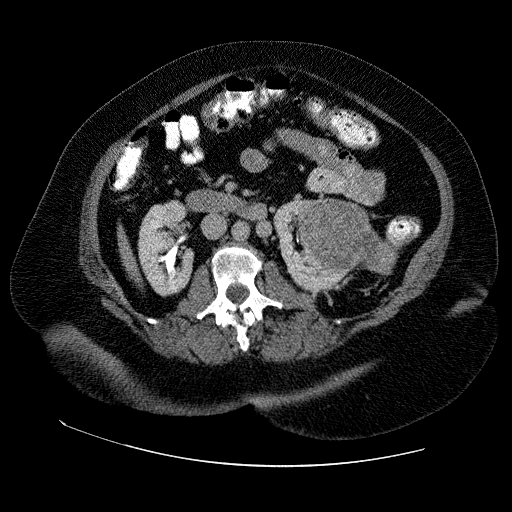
Picture 1: Delayed-phase CT, axial slice, soft-tissue window.
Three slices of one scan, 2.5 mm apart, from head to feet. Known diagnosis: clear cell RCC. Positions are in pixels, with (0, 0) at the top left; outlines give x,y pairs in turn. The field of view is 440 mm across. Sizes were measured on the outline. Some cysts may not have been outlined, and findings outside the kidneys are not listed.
| Finding | Details | Position |
|---|---|---|
| Right kidney | 83 × 49 mm | outline (176,201,182,203,186,211,182,220,187,224,187,238,183,243,193,251,192,270,187,284,181,291,162,296,154,291,141,268,138,252,139,231,143,218,152,206) |
| Left kidney | – | outline (295,200,311,200,299,212,297,228,291,232,292,240,294,241,297,231,299,242,294,248,303,250,310,263,325,271,346,273,331,289,315,293,307,291,295,284,287,271,278,247,279,240,273,222,277,210,285,203) |
| Left renal mass | 95 × 63 mm | outline (326,198,355,203,364,208,372,229,381,239,390,244,396,253,391,272,381,274,358,265,347,272,340,273,325,270,311,263,303,250,297,231,299,211,308,203) |
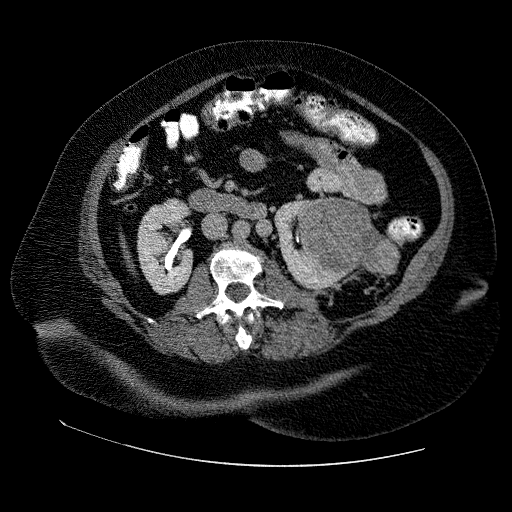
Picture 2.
| Finding | Details | Position |
|---|---|---|
| Right kidney | 84 × 49 mm | outline (173,198,186,203,190,211,185,218,189,236,185,244,192,251,192,264,188,279,181,289,160,294,153,289,141,270,137,233,142,217,151,206) |
| Left kidney | – | outline (309,200,297,215,296,232,299,242,295,247,318,270,345,276,331,286,317,290,307,288,296,282,287,269,278,245,274,220,278,208,285,203) |
| Left renal mass | 98 × 68 mm | outline (328,196,341,197,365,205,374,228,391,240,399,251,400,256,395,273,382,276,356,268,346,275,339,275,319,270,304,257,297,232,300,210,312,200) |
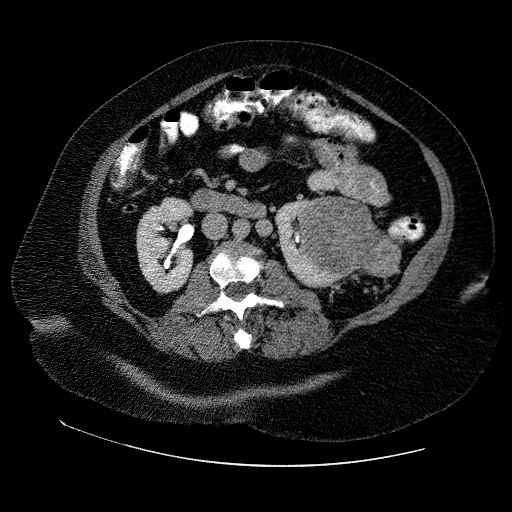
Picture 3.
| Finding | Details | Position |
|---|---|---|
| Right kidney | 83 × 50 mm | outline (167,197,174,197,186,201,193,210,188,219,190,237,187,244,193,256,186,282,176,290,160,292,153,289,142,274,136,249,136,232,141,217,149,207,160,204) |
| Left kidney | – | outline (309,201,297,216,298,250,306,261,318,271,340,278,332,284,321,287,308,286,299,282,287,267,279,245,275,220,278,210,286,203) |
| Left renal mass | 100 mm in long axis | outline (324,196,341,196,366,204,377,228,401,250,399,271,386,277,355,270,345,277,318,271,299,250,297,227,299,211,312,199) |